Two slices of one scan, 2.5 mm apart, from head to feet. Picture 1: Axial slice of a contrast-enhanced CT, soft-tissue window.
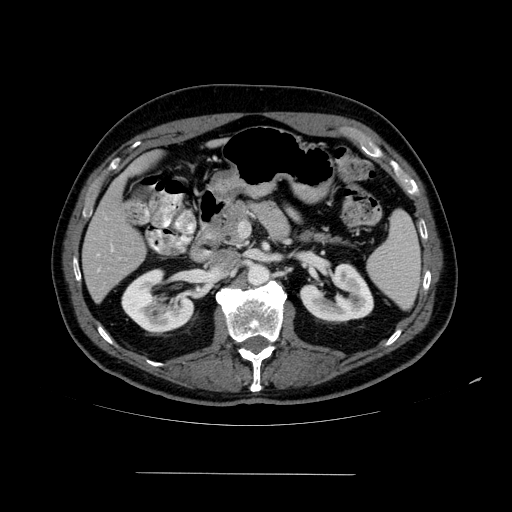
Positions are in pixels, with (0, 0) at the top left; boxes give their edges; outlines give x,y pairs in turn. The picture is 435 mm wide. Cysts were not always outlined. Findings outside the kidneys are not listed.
[{"finding": "right kidney (part 1 of 2)", "details": "63 × 54 mm", "outline": "(156,268,163,270,166,282,155,290,155,294,164,293,170,298,185,290,193,305,192,315,184,325,163,332,152,332,140,327,125,312,121,303,125,289,132,280)"}, {"finding": "right kidney (part 2 of 2)", "details": "7 × 4 mm", "box": "(left=170, top=285, right=178, bottom=289)"}, {"finding": "left kidney", "details": "64 mm in long axis", "outline": "(350,265,370,291,371,312,363,317,341,321,324,320,313,315,305,307,300,297,300,290,307,284,314,284,331,301,338,296,346,296,347,292,336,286,332,275,337,266)"}]
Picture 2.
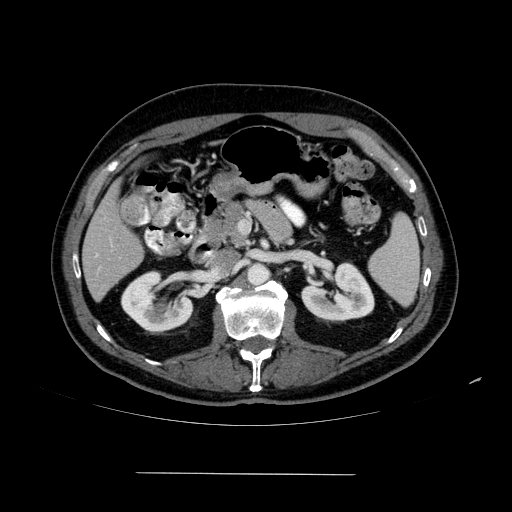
[{"finding": "right kidney (part 1 of 2)", "details": "62 mm in long axis", "outline": "(157,271,166,283,157,291,157,297,166,295,169,301,185,290,192,301,192,313,177,327,149,331,140,327,122,308,121,297,125,288,140,275)"}, {"finding": "right kidney (part 2 of 2)", "details": "7 × 4 mm", "box": "(left=169, top=285, right=176, bottom=289)"}, {"finding": "left kidney", "details": "63 × 50 mm", "outline": "(343,263,349,263,357,268,372,292,372,312,345,320,328,320,315,315,306,307,302,299,302,289,308,285,316,285,326,290,327,297,332,300,336,294,342,292,335,282,336,268)"}]